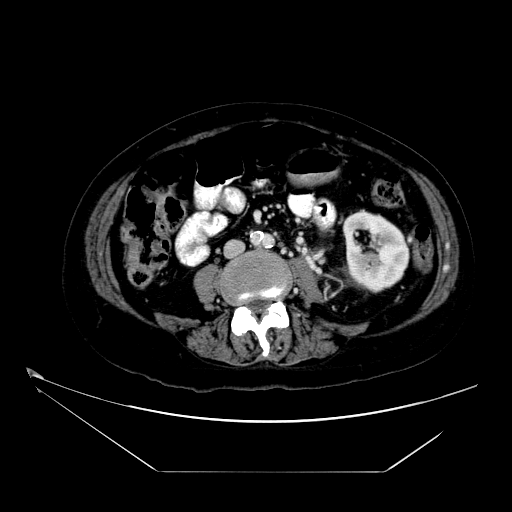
Picture 1: Axial slice of a contrast-enhanced CT, soft-tissue window (W 300, L 70).
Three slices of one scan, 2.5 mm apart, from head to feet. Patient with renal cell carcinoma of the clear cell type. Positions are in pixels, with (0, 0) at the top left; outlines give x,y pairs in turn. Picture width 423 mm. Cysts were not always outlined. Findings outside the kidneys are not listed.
Left kidney: 69 × 53 mm; outline (355,212,380,214,398,227,408,246,408,264,402,277,392,286,378,292,362,287,350,276,342,228,346,217).
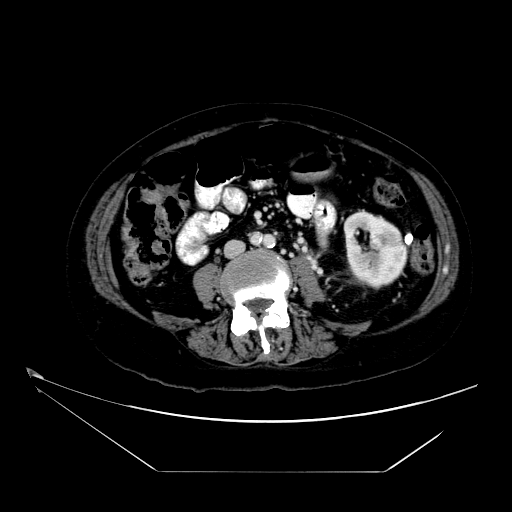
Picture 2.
Left kidney: 67 × 51 mm; outline (355,212,369,212,398,227,408,250,405,266,398,278,379,289,356,279,347,260,343,225).
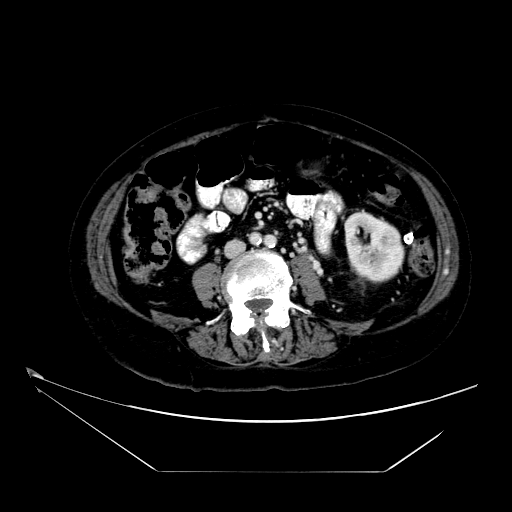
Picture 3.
The picture shows the left kidney, 63 × 48 mm; outline (367,212,397,228,404,249,404,258,398,273,390,279,373,282,360,276,351,267,345,244,344,223,351,214).